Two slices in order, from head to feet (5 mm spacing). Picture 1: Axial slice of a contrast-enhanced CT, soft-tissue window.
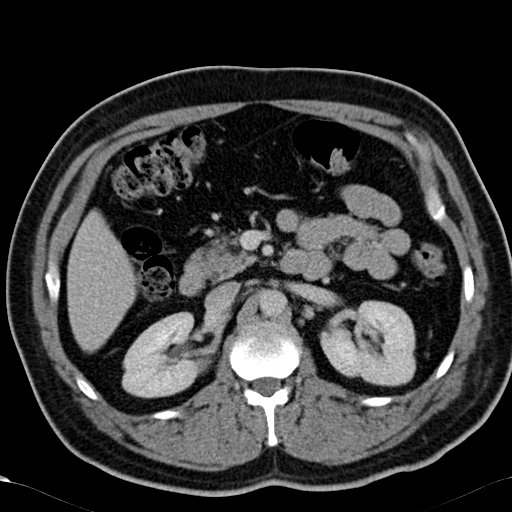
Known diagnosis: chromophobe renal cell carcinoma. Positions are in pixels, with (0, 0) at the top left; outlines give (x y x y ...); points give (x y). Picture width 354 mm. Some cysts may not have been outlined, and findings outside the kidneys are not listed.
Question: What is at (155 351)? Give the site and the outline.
Answer: Right kidney, 71 × 50 mm; outline (185 311 191 313 192 330 200 330 200 340 191 342 192 348 209 347 213 349 208 355 206 369 189 386 171 395 143 397 127 392 121 384 123 362 133 341 149 325 172 313).
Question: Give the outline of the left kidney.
Answer: Outline (364 300 379 300 398 306 407 313 413 326 415 368 412 378 404 384 389 386 364 381 360 376 348 376 331 366 324 354 320 343 321 331 331 319 349 309 357 308), 71 mm in long axis.
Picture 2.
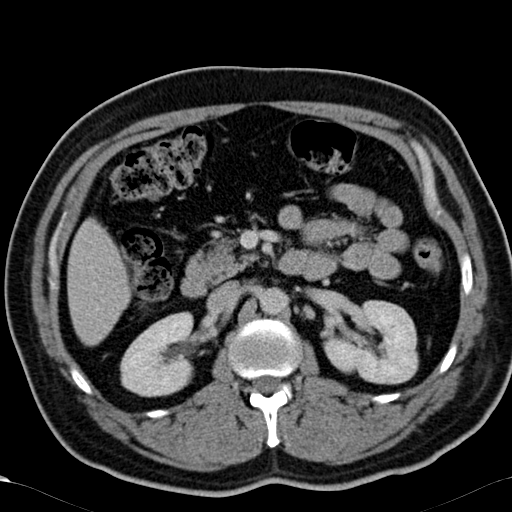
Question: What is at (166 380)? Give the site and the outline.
Answer: Right kidney, 69 × 48 mm; outline (189 312 193 320 192 331 197 335 194 350 188 357 193 369 190 382 178 391 166 395 142 396 129 391 121 384 120 363 130 344 158 320 173 313).
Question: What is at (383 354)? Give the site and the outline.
Answer: Left kidney, 70 × 57 mm; outline (367 300 384 300 408 312 417 335 417 370 409 380 396 384 374 383 363 380 357 372 345 373 336 369 326 356 323 347 324 331 342 321 349 329 356 330 349 313).